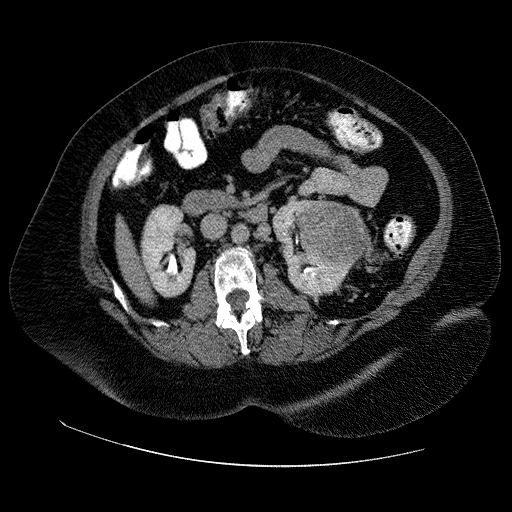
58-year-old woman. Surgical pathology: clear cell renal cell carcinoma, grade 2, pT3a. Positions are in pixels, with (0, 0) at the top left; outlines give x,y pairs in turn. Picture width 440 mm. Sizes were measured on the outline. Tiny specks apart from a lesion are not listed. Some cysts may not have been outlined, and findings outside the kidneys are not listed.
[{"finding": "right kidney", "details": "81 mm in long axis", "outline": "(163,204,174,205,181,210,181,222,186,224,187,230,185,236,189,245,195,252,195,263,188,286,181,293,170,297,164,297,155,290,141,257,143,226,150,211)"}, {"finding": "left kidney", "outline": "(290,201,313,201,297,216,299,250,305,251,311,259,321,265,351,265,336,291,320,295,317,299,298,291,290,281,280,250,281,244,272,226,273,216)"}, {"finding": "tumor in the left kidney", "details": "84 mm in long axis", "outline": "(315,201,333,201,355,207,366,225,374,250,384,254,385,258,379,263,371,263,364,257,353,265,318,263,306,254,300,243,298,216)"}]
Delayed-phase CT, axial slice, soft-tissue window.